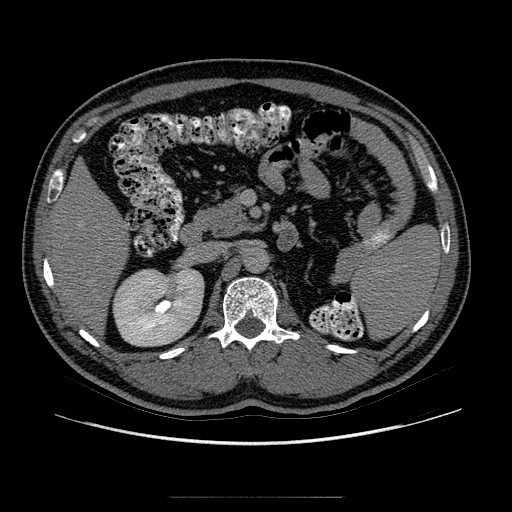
Axial slice of a delayed-phase CT, soft-tissue window (W 450, L 110), mean of 5 thin slices.
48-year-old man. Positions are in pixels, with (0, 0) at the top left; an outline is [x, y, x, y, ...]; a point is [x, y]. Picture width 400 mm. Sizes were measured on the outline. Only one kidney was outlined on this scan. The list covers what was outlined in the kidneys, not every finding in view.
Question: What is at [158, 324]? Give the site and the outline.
Answer: Right kidney, 7.9 × 6.2 cm; outline [188, 268, 203, 276, 204, 294, 200, 313, 196, 322, 178, 339, 163, 345, 135, 346, 122, 338, 112, 308, 118, 288, 129, 276, 144, 269, 154, 269, 167, 275].